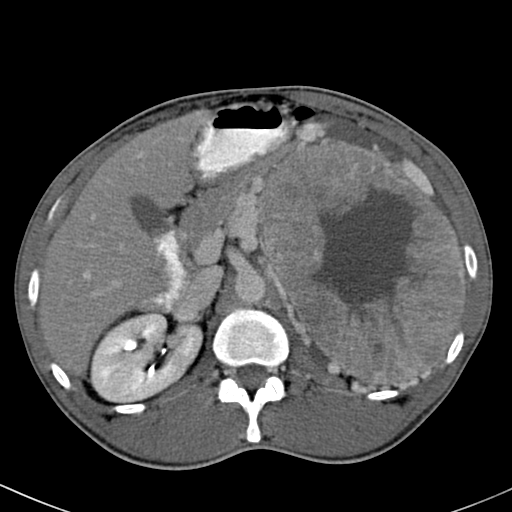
Picture 1: Contrast-enhanced CT, axial slice, soft-tissue window (W 450, L 110).
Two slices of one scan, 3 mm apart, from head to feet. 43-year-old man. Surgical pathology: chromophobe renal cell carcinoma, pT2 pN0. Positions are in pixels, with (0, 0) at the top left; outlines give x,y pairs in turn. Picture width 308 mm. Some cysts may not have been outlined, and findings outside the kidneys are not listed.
- Right kidney: 7.5 cm in long axis; outline (155,313,166,317,168,333,172,332,179,322,196,324,200,327,202,342,195,359,181,378,161,392,136,402,117,403,101,398,92,387,90,372,93,353,103,336,123,320,137,315)
- Region outlined for the mass in the left kidney: outline (326,141,342,142,357,147,368,156,358,157,366,165,374,164,378,167,384,168,385,182,394,187,407,184,433,201,445,213,453,228,459,246,464,274,463,308,458,327,446,344,443,358,428,374,403,387,381,384,368,387,361,384,352,376,341,372,329,363,311,339,300,329,297,314,285,297,277,273,270,266,260,244,258,206,259,196,265,187,265,177,275,164,298,147)
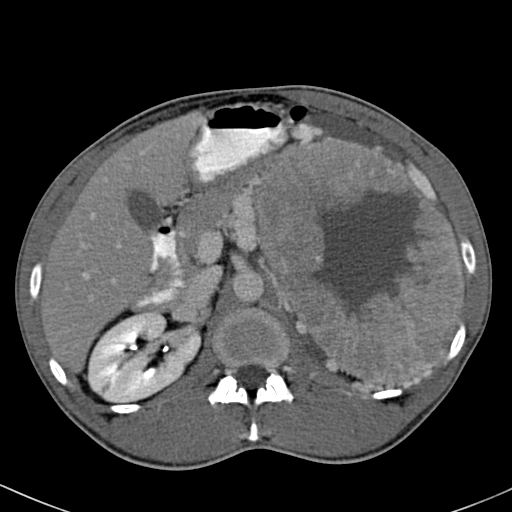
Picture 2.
- Right kidney: 7.4 × 4.9 cm; outline (152,312,161,314,166,319,167,330,189,327,198,330,201,336,200,347,180,377,148,397,135,402,108,402,93,392,88,384,88,361,93,348,107,329,122,319,136,314)
- Region outlined for the mass in the left kidney: outline (331,137,358,144,368,153,357,154,363,163,387,168,381,182,391,189,409,189,443,213,449,222,463,275,463,302,443,358,430,372,415,382,404,385,364,383,335,368,299,327,296,315,285,299,276,275,260,247,254,196,255,188,262,181,260,176,275,154,292,144)